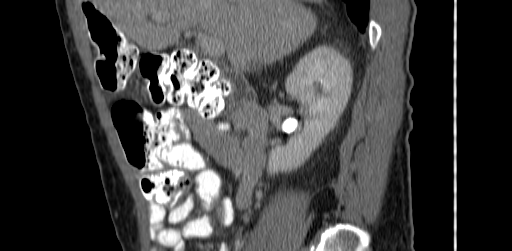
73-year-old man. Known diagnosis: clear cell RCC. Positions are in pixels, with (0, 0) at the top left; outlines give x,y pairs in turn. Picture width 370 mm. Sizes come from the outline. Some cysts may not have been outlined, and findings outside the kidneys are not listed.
FINDINGS: Right kidney: about 145 HU; outline (320,45,333,47,348,59,352,68,352,88,346,108,333,129,302,165,290,172,269,174,267,169,269,152,272,147,285,141,292,134,293,118,301,117,296,112,290,113,290,107,297,108,298,104,287,96,285,78,299,59,312,48).
Sagittal reformat of a delayed-phase CT, soft-tissue window (W 450, L 110).